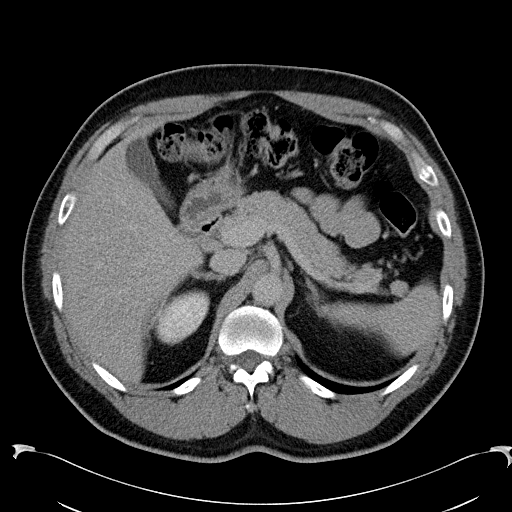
Picture 1: Contrast-enhanced CT, axial slice, soft-tissue window (W 350, L 50).
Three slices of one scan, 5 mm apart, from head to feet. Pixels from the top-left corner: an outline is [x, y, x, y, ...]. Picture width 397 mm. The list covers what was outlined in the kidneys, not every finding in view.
- Right kidney: 52 × 33 mm, averaging 105 HU; outline [194, 289, 205, 291, 209, 298, 208, 310, 196, 331, 186, 338, 172, 344, 165, 343, 158, 339, 153, 328, 153, 319, 162, 304, 170, 297]
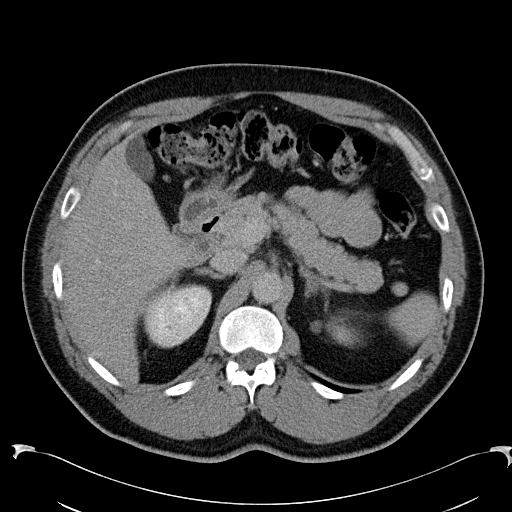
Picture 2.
| Finding | Details | Position |
|---|---|---|
| Right kidney | 62 × 44 mm, averaging 115 HU | outline [194, 283, 207, 286, 212, 296, 210, 308, 192, 336, 166, 348, 150, 342, 143, 328, 142, 314, 150, 297, 170, 285] |
| Left kidney | 32 × 18 mm, about 25 HU | outline [337, 317, 344, 320, 359, 330, 362, 336, 362, 342, 357, 342, 351, 347, 343, 345, 332, 339, 326, 330, 325, 325, 331, 318] |
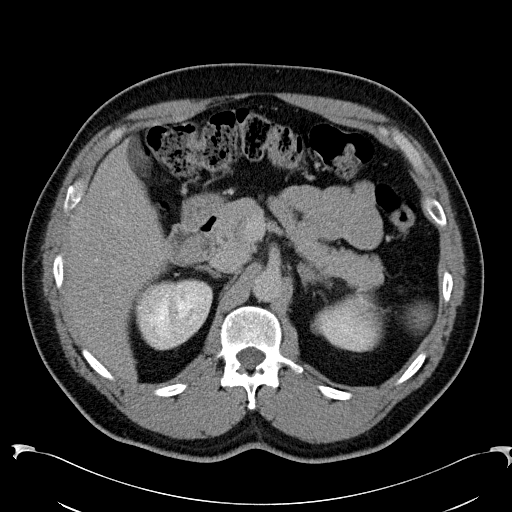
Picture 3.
| Finding | Details | Position |
|---|---|---|
| Right kidney | 67 × 53 mm, mean 125 HU | outline [188, 279, 206, 282, 212, 290, 210, 309, 201, 326, 190, 339, 175, 347, 161, 350, 155, 349, 142, 339, 135, 321, 134, 311, 137, 300, 148, 285, 160, 281] |
| Left kidney | 55 × 48 mm | outline [357, 291, 368, 292, 372, 295, 381, 311, 382, 336, 377, 345, 369, 350, 353, 351, 340, 348, 319, 333, 320, 323, 314, 319, 317, 312] |